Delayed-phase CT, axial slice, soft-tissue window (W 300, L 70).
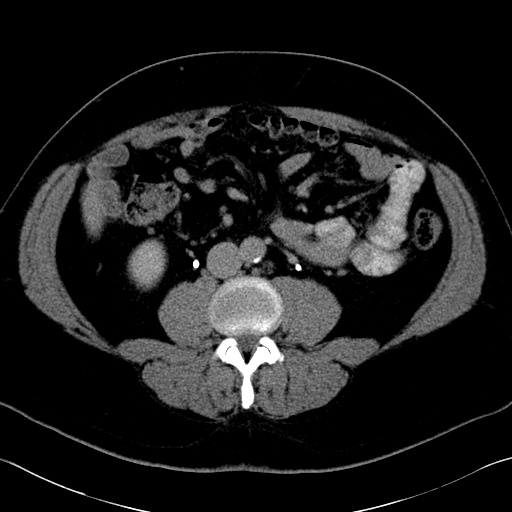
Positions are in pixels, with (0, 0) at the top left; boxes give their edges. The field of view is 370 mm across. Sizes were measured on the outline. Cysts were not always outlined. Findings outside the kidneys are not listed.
The right kidney is seen (4.0 × 2.8 cm); box (left=127, top=239, right=167, bottom=291).